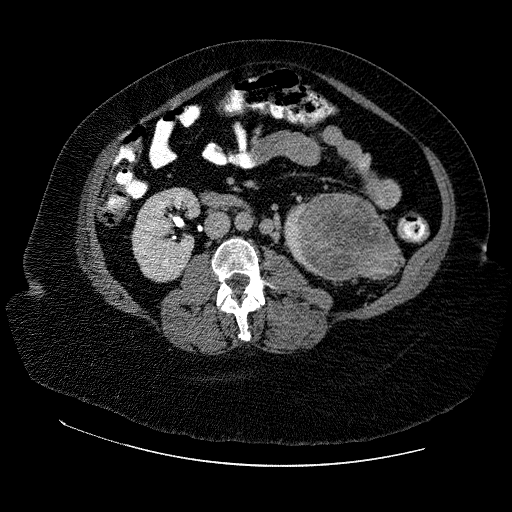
TECHNIQUE: Axial slice of a delayed-phase CT, soft-tissue window (W 400, L 90).
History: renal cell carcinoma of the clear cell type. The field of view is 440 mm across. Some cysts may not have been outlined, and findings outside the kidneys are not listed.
FINDINGS:
1. Right kidney: 8.4 cm in long axis.
2. Left kidney.
3. A tumor in the left kidney is seen (10.2 × 7.7 cm).